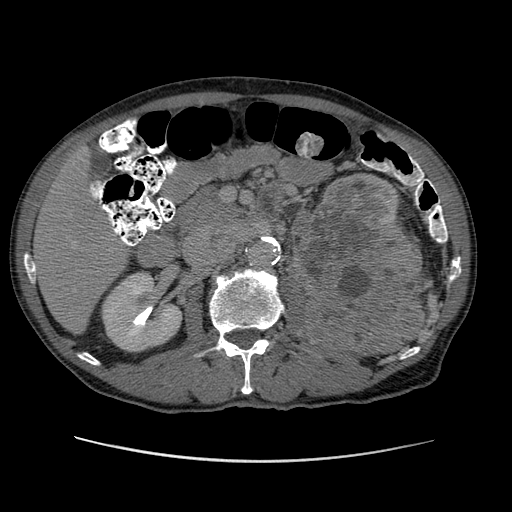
Axial slice of a delayed-phase CT, soft-tissue window (W 450, L 110).
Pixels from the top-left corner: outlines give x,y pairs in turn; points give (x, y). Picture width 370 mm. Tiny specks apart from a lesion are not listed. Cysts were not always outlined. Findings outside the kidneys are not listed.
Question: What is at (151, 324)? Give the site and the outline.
Answer: Right kidney, 6.0 × 5.9 cm, averaging 165 HU; outline (143,271,154,277,164,290,165,295,179,307,182,319,179,328,165,343,143,351,131,352,116,347,107,337,101,310,103,301,113,286,128,275).
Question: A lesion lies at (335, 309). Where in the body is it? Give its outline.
Answer: Left renal mass, 13.3 × 9.6 cm, about 70 HU; outline (355,173,373,174,386,187,393,212,419,245,422,272,427,277,427,290,421,297,426,314,424,326,416,339,407,342,400,349,385,354,359,355,349,350,332,350,311,344,304,325,306,296,298,283,287,272,292,256,290,230,298,209,303,207,313,208,326,185,338,177).
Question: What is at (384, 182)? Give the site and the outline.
Answer: Left kidney, about 130 HU; outline (376,175,389,182,398,195,398,207,396,213,393,209,389,190).
Tissue diagnosis of the left renal mass: renal cell carcinoma of the clear cell type.